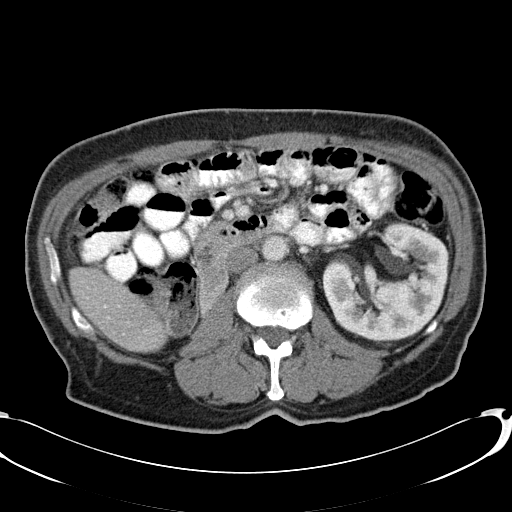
Picture 1: Contrast-enhanced CT (venous phase), axial slice, soft-tissue window (W 350, L 50).
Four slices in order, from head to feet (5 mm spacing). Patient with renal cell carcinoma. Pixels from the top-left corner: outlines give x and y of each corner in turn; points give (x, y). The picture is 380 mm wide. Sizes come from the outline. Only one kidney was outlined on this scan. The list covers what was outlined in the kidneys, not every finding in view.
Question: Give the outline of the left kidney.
Answer: <outline>400 223 433 235 440 239 446 249 447 278 438 308 419 330 399 339 373 340 347 329 336 320 323 288 323 275 328 264 334 262 347 264 362 300 362 307 377 311 371 299 372 290 366 279 367 272 374 276 375 288 386 282 412 283 421 273 420 264 413 256 406 252 394 252 385 243 385 229 389 225</outline>.
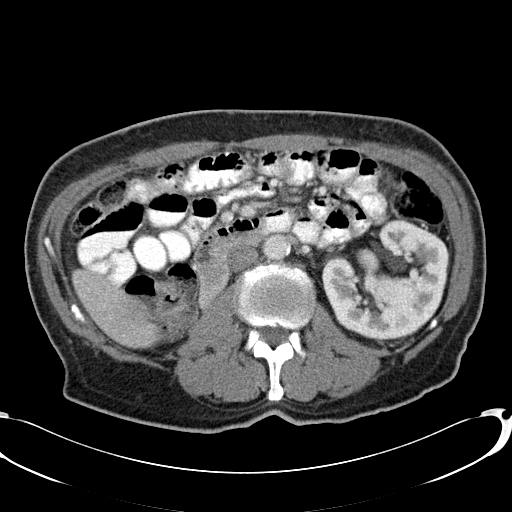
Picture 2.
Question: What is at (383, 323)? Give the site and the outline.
Answer: Left kidney; <outline>402 220 432 233 444 244 448 261 442 295 432 315 414 331 396 338 368 337 347 328 336 317 324 289 323 269 330 260 346 260 354 271 357 292 364 301 362 306 369 305 375 308 371 296 365 288 366 274 358 260 358 253 362 250 372 251 378 260 376 273 380 276 406 279 418 274 421 265 413 255 402 250 391 251 383 244 380 236 386 223</outline>.
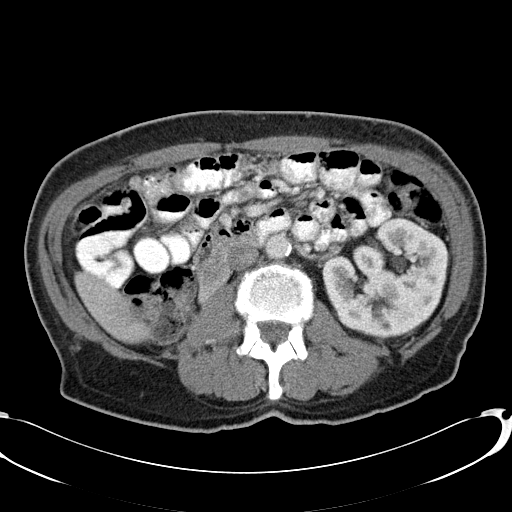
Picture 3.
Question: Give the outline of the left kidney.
Answer: <outline>405 219 439 237 445 246 447 253 446 272 438 303 433 312 417 325 405 332 388 337 366 333 346 325 340 320 327 294 322 273 325 263 339 257 348 259 354 267 356 277 354 292 359 295 363 293 367 279 354 258 356 249 365 246 379 250 383 258 384 270 399 277 408 274 417 265 415 255 408 254 403 249 388 249 377 234 379 227 387 221</outline>, 96 mm in long axis.
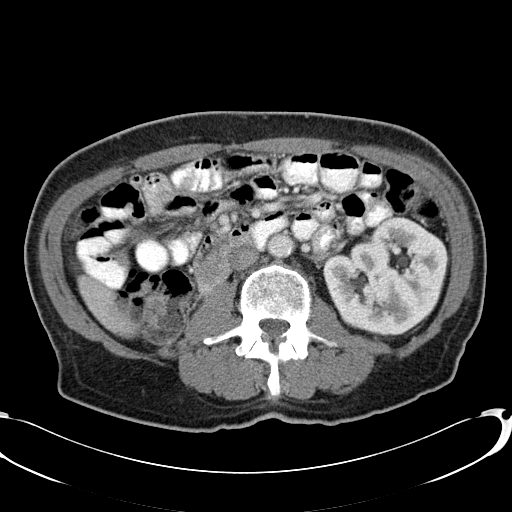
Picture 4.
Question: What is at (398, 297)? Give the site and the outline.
Answer: Left kidney, 94 × 84 mm; <outline>393 218 405 218 437 237 445 248 446 267 436 303 420 321 399 333 383 334 347 322 328 290 323 273 326 262 336 256 350 256 356 245 369 242 383 222</outline>.